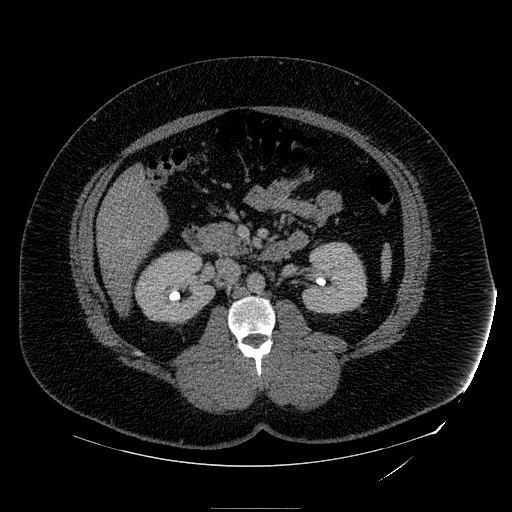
Contrast-enhanced CT, axial slice, soft-tissue window (W 400, L 90).
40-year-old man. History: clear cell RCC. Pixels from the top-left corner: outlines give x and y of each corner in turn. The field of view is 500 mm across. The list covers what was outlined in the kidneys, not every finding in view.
| Finding | Details | Position |
|---|---|---|
| Right kidney | 81 mm in long axis, mean 125 HU | <outline>173 250 190 250 202 259 210 278 208 283 215 290 213 298 196 316 180 324 148 319 135 299 135 285 138 276 151 260</outline> |
| Left kidney | 76 × 68 mm, mean 120 HU | <outline>335 241 349 244 362 260 364 267 367 290 366 296 358 307 338 313 314 312 307 309 302 298 303 290 306 288 302 283 304 281 309 284 313 283 304 276 305 269 310 264 309 260 310 251 321 244</outline> |